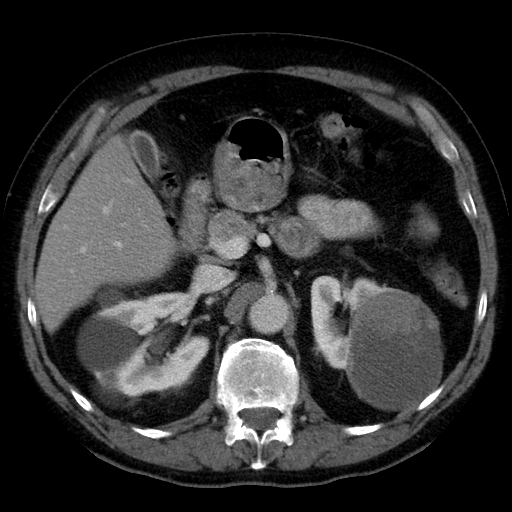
Picture 1: Axial slice of a contrast-enhanced CT (venous phase), soft-tissue window (W 450, L 110).
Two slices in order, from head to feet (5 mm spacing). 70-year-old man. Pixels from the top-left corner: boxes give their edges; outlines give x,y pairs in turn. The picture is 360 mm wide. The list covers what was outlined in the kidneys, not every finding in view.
The picture shows the right kidney (part 1 of 2), 7 × 4 mm; box (left=94, top=372, right=101, bottom=380). The picture shows the right kidney (part 2 of 2), outline (162,292,182,293,181,303,187,315,187,323,184,325,177,323,174,326,173,336,168,347,172,350,189,327,192,334,201,335,208,338,209,346,207,353,189,379,182,385,149,391,138,396,126,396,117,385,115,372,132,356,138,337,128,325,113,317,100,315,98,311,129,299,140,299). A right renal cyst or adjoining cysts (part 1 of 2) is seen (67 × 43 mm, mean 20 HU); outline (97,312,100,315,113,318,128,325,137,337,132,355,114,371,116,385,124,396,123,401,116,405,100,399,94,387,101,378,100,373,87,369,78,353,81,327). Right renal cyst or adjoining cysts (part 2 of 2): 21 mm in long axis; outline (103,285,112,285,118,287,122,290,124,298,124,300,111,306,101,307,95,299,95,295,99,287). The picture shows the left kidney, outline (323,275,350,282,364,277,393,288,370,296,355,309,349,324,345,370,334,368,325,362,312,332,310,288,316,277). A tumor in the left kidney is seen (86 × 68 mm, averaging 40 HU); outline (393,289,417,295,430,308,438,322,442,372,439,382,409,410,385,410,358,398,346,370,350,323,355,310,370,296).
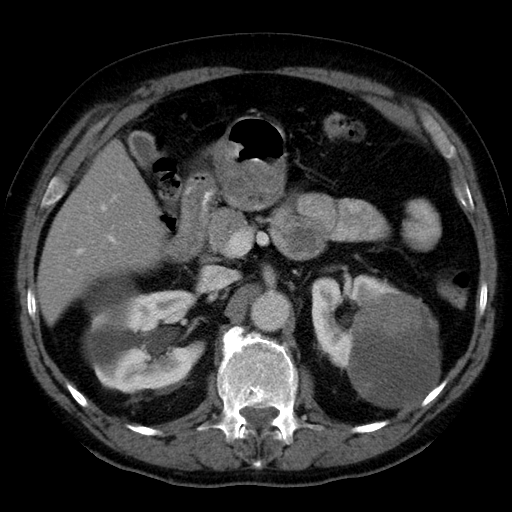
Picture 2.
Right kidney (part 1 of 2): 13 mm in long axis; outline (99,316,103,316,108,319,108,321,96,325,91,324,92,319). Right kidney (part 2 of 2): outline (164,290,191,293,194,302,186,317,190,332,176,345,185,346,194,340,202,340,205,348,187,378,160,388,130,394,102,386,93,366,105,369,115,365,131,346,131,333,117,322,132,298,141,293). The picture shows a right renal cyst or adjoining cysts, 69 mm in long axis, averaging 25 HU; outline (127,275,137,294,116,321,131,333,131,345,115,365,105,368,92,366,84,356,82,337,87,327,109,319,102,315,93,318,84,304,84,291,98,277). The picture shows the left kidney, outline (365,274,383,279,399,290,374,294,360,306,354,315,350,327,350,345,346,367,344,369,335,366,321,349,312,324,312,283,317,278,325,276,336,279,341,287,343,278). Tumor in the left kidney: 83 × 67 mm, averaging 40 HU; outline (401,291,420,299,437,323,437,347,441,355,437,383,417,404,384,407,359,397,351,383,346,369,351,345,350,332,356,311,370,298,381,293).
Tissue diagnosis of the tumor in the left kidney: papillary RCC.